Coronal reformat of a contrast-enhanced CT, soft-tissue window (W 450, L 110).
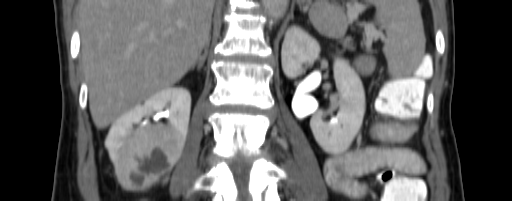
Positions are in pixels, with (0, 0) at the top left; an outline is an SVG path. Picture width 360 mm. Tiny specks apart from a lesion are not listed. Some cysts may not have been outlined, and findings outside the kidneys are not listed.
The picture shows the right kidney, about 200 HU; outline M174 86L187 88L191 96L187 131L183 142L181 134L171 123H146L136 128L118 145L112 161L104 146V140L116 118L141 104L159 90Z. The picture shows a right renal mass, 5.6 × 4.0 cm, averaging 115 HU; outline M146 124H171L181 134L183 143L181 153L169 174L145 191L124 189L118 183L114 172L113 158L118 146L136 128Z. Left kidney (part 1 of 2): 3.8 × 2.7 cm; outline M298 26L317 40L320 50L318 59L313 65L307 68L301 76L290 78L286 76L283 69L282 46L288 28Z. The left kidney (part 2 of 2) is seen (6.9 × 3.7 cm, mean 180 HU); outline M335 56H339L347 60L361 79L365 109L362 123L349 148L342 153H327L312 133L310 119L318 105L321 108L325 109L330 103L325 95L324 85L329 83L331 91H336L333 61Z.
Pathology of the right renal mass: renal cell carcinoma of the clear cell type.